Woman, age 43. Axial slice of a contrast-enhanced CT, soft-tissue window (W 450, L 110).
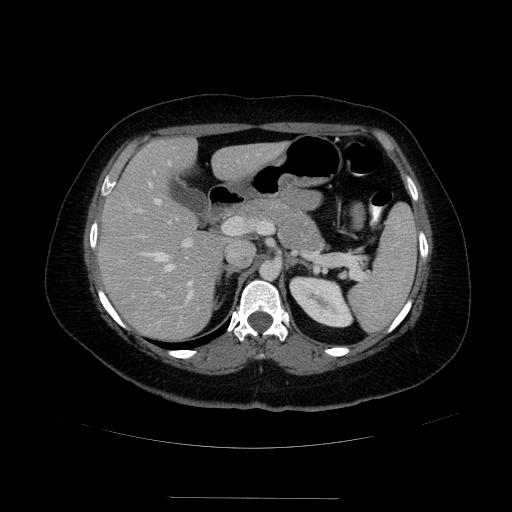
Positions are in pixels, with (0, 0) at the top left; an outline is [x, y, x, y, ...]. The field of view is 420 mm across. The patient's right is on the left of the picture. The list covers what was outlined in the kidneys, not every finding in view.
The picture shows the left kidney, 62 mm in long axis; outline [296, 276, 312, 276, 337, 283, 353, 318, 351, 324, 339, 327, 315, 321, 294, 299, 289, 288, 290, 280].